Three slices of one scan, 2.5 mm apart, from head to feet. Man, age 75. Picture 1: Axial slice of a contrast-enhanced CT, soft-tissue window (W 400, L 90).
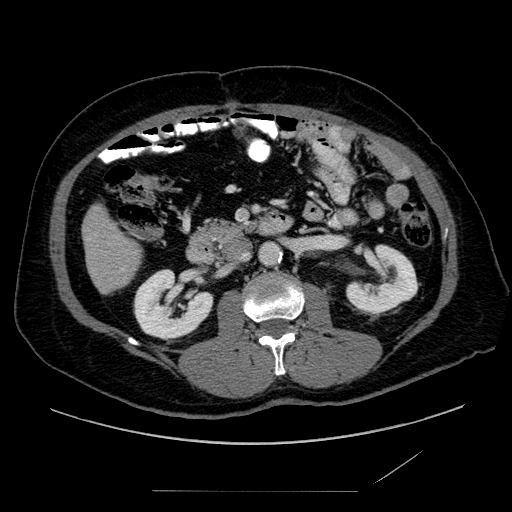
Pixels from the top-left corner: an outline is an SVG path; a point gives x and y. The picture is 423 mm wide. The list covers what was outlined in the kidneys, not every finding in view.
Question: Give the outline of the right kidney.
Answer: Outline M165 269L172 270L176 279L181 274L189 281L179 295L178 300L184 304L187 301L182 298L184 293L197 286L198 290L208 291L212 296L211 310L196 329L169 339L145 333L133 311L138 287L153 273Z, 67 × 58 mm.
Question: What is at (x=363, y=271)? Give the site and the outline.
Answer: Left kidney (part 1 of 2), 12 × 5 mm; outline M359 269L367 271L363 274H355L354 273V271Z.
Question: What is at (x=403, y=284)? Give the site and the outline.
Answer: Left kidney (part 2 of 2), 61 × 52 mm; outline M382 244L402 253L410 261L415 271L418 288L409 300L389 310L373 313L354 307L347 298L346 289L351 281L369 283L379 281L380 277L369 262L376 246Z.
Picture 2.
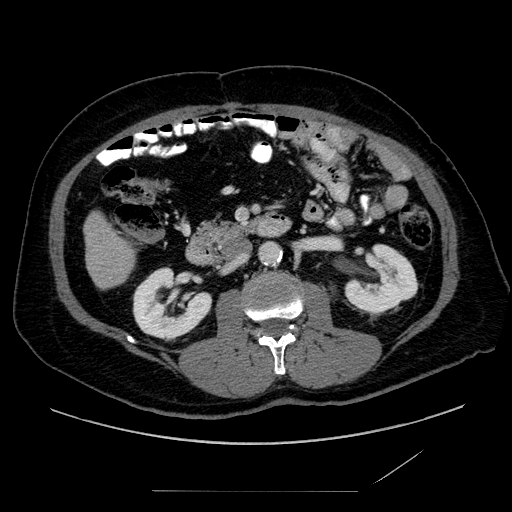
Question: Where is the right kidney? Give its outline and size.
Answer: Outline M164 267L172 269L175 274H182L188 281L181 286L177 300L188 291H205L211 297V307L193 329L171 339L143 332L133 315V293L136 287L150 273Z, 67 × 59 mm.
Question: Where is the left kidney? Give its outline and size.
Answer: Outline M383 244L409 261L418 287L412 297L388 310L377 313L361 310L350 303L344 288L353 277L371 283L379 281V278L369 277L355 272L360 267H368L372 246Z, 62 × 57 mm, about 170 HU.
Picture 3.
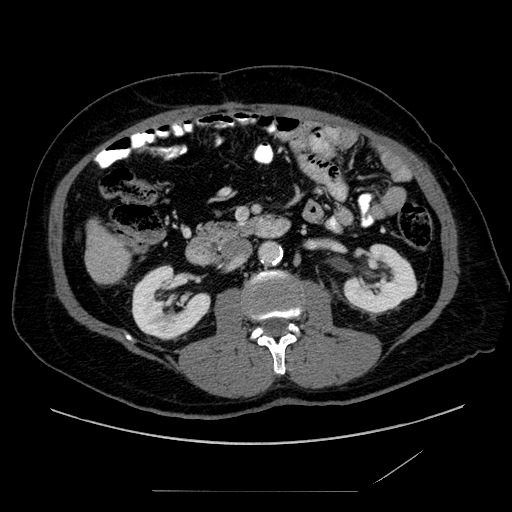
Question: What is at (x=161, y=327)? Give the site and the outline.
Answer: Edge of the right renal mass, 13 × 12 mm; outline M164 318L169 320L170 322L165 332H160L156 329V323L158 320Z.
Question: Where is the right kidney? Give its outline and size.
Answer: Outline M164 265H171L174 273H181L187 281L172 291L178 292V300L186 291L194 294L204 292L210 298L209 308L191 329L171 339H161L143 332L133 319V289L137 281L149 271Z, 67 × 60 mm.
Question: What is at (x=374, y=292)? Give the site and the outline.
Answer: Left kidney, 62 × 56 mm; outline M374 244H383L408 261L417 283V289L411 297L401 301L394 308L380 312L363 310L350 304L343 289L345 281L353 275H358L359 267L367 265L370 247Z.